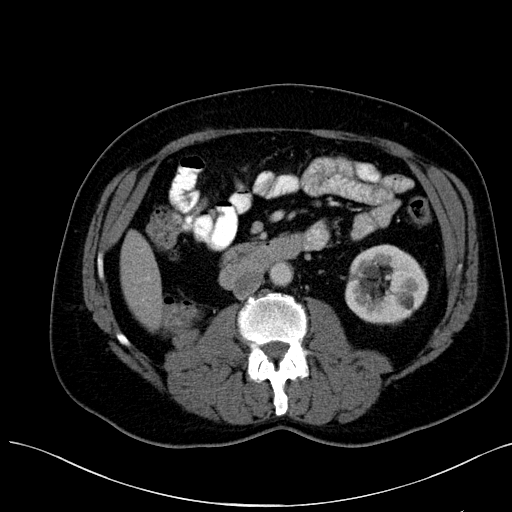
Picture 1: Axial slice of a contrast-enhanced CT, soft-tissue window.
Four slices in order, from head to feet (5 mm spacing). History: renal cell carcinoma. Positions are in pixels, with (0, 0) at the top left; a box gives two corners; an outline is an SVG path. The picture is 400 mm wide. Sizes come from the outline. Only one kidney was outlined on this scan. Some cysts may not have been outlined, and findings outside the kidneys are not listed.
Left kidney: 66 mm in long axis; outline M391 245L412 255L427 280V292L420 307L398 323L365 321L349 309L345 298L352 260L359 253L375 246Z. Mass in the left kidney: 13 × 12 mm; outline M404 294L411 295L413 297V306L410 309L403 307L399 303V298Z.
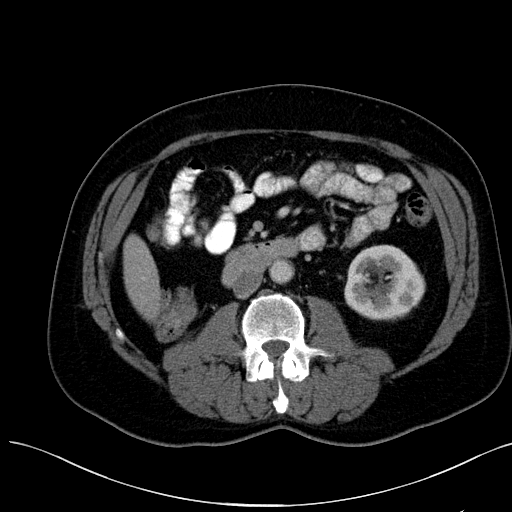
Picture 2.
The picture shows the left kidney, 64 mm in long axis; outline M389 245L404 252L415 262L424 280V292L417 305L396 319L375 320L365 317L350 308L345 299L344 291L351 261L358 252L373 246Z. The picture shows a mass in the left kidney, 10 × 6 mm; box x1=400 y1=296 x2=412 y2=303.
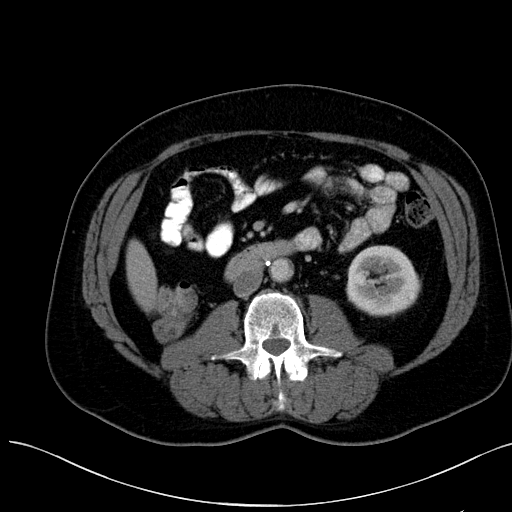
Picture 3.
The left kidney is seen (59 × 56 mm); outline M390 246L409 258L420 280V291L413 304L395 314L377 316L358 309L349 301L346 289L349 266L358 252L367 248Z.
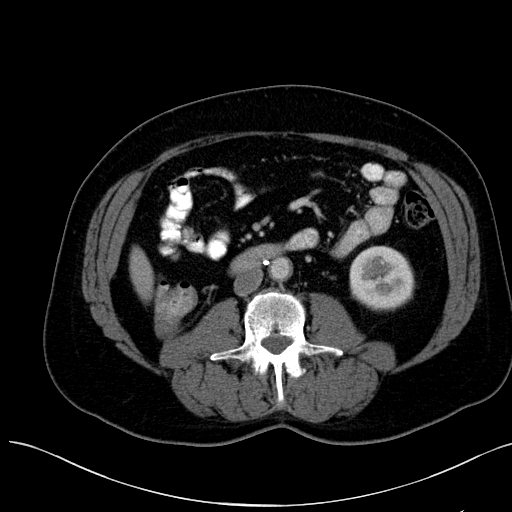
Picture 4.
The left kidney is seen (56 × 50 mm); outline M374 246L389 247L402 254L413 272L415 286L412 299L392 310H373L353 299L350 293L349 270L352 261L360 252Z.